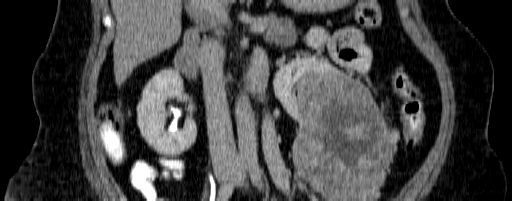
Coronal reformat of a delayed-phase CT, soft-tissue window.
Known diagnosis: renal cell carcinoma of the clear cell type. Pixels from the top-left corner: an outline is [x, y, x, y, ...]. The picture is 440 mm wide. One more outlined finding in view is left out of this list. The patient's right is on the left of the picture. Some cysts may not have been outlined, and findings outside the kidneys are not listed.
[{"finding": "right kidney", "details": "7.7 × 5.1 cm", "outline": "[165, 67, 170, 67, 181, 75, 183, 89, 195, 106, 192, 115, 196, 125, 195, 139, 187, 150, 173, 156, 158, 153, 150, 147, 141, 135, 137, 123, 136, 109, 142, 90, 152, 76]"}, {"finding": "left kidney", "outline": "[299, 55, 312, 55, 328, 61, 299, 78, 292, 118, 275, 95, 273, 80, 275, 73, 283, 64]"}]